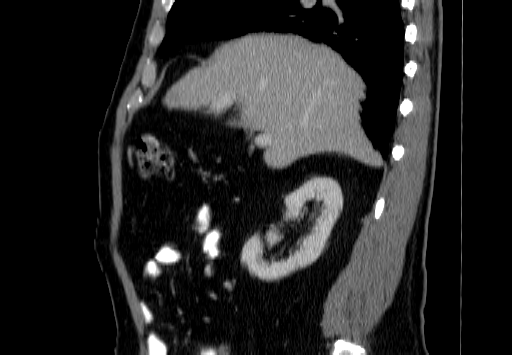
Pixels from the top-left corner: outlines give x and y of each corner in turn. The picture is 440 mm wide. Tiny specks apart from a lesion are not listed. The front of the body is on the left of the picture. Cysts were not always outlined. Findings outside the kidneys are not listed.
- Right kidney: <outline>315 175 325 175 337 181 343 195 342 209 324 249 316 261 269 281 252 275 241 260 244 244 256 233 263 241 270 224 281 221 285 195</outline>
Venous-phase CT, sagittal reformat, soft-tissue window (W 400, L 90).